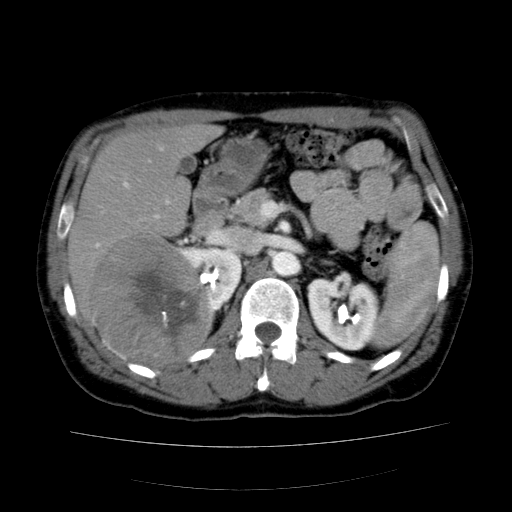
Picture 1: Contrast-enhanced CT, axial slice, soft-tissue window (W 300, L 70).
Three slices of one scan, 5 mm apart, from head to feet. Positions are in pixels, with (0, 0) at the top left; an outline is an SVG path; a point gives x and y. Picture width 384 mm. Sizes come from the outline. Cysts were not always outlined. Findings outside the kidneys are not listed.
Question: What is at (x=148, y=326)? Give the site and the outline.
Answer: Mass in the right kidney, 103 × 89 mm, averaging 60 HU; outline M141 235L159 236L179 248L195 268L208 293L214 314L211 329L202 345L179 364L161 369L122 358L107 349L88 315V293L97 264L119 241Z.
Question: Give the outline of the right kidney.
Answer: Outline M176 246L227 249L238 255L241 264L240 280L231 298L214 313L208 293L195 267Z, averaging 175 HU.
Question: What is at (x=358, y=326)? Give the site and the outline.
Answer: Left kidney, 64 × 52 mm; outline M350 277L355 283H367L374 289L379 307L372 334L364 347L357 350L343 349L318 330L309 309L307 295L308 285L314 279Z.
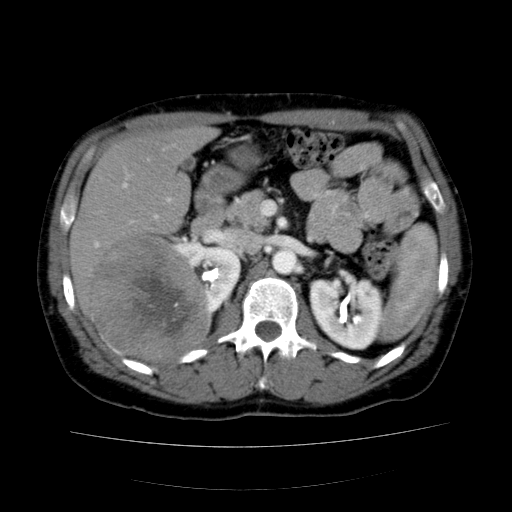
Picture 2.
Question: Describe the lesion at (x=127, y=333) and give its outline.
Answer: Mass in the right kidney, 100 × 88 mm, mean 60 HU; outline M142 235L157 236L167 240L188 258L206 293L208 309L212 316L209 331L204 341L175 362L165 365L151 364L116 354L101 339L85 313L89 284L97 264L104 253L120 241Z.
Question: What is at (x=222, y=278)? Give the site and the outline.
Answer: Right kidney; outline M196 241L207 246L228 249L238 257L240 262L238 281L229 298L212 314L209 309L206 293L188 258L172 243Z.
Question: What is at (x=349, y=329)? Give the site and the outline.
Answer: Left kidney, 65 mm in long axis; outline M352 276L358 280L368 279L378 287L382 306L374 342L363 349H351L332 341L319 328L313 315L309 299L311 281Z.
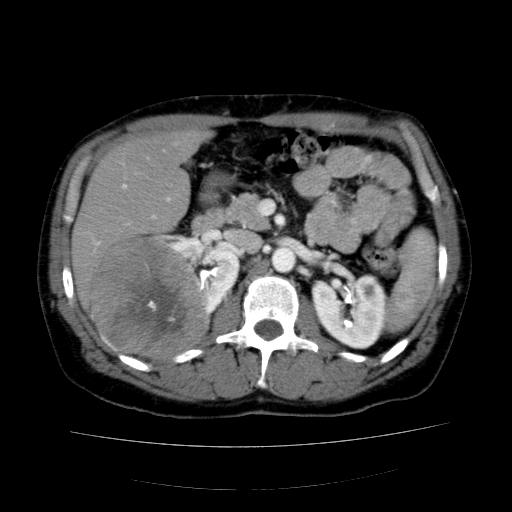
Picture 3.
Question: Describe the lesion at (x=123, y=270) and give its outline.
Answer: Mass in the right kidney, 98 × 87 mm, averaging 60 HU; outline M138 236H157L185 258L206 297V309L210 316L208 330L196 345L162 361L119 352L104 342L88 315L87 294L91 277L100 259L111 245Z.
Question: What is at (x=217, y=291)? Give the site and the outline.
Answer: Right kidney; outline M180 237H194L206 244L225 247L238 258L237 278L210 315L207 310V297L193 269L169 241Z.
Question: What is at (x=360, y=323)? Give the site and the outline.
Answer: Left kidney, 64 × 55 mm; outline M370 275L378 280L386 297L381 333L374 344L365 348H353L327 333L317 316L312 298V286L317 280L337 278L344 282V277Z.
Tissue diagnosis of the mass in the right kidney: chromophobe RCC.